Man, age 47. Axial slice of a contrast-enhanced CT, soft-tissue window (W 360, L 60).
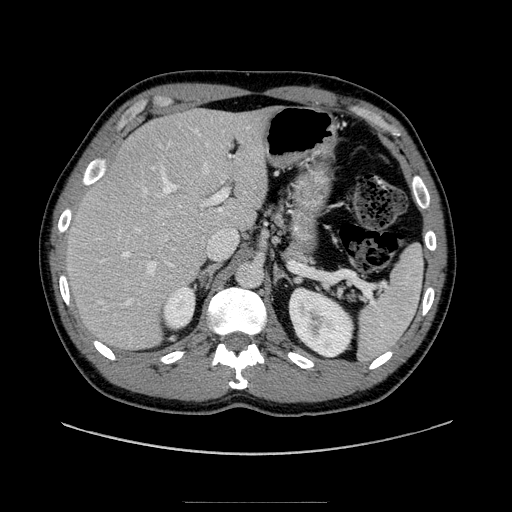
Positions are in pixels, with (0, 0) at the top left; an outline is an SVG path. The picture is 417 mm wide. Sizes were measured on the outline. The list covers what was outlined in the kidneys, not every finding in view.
FINDINGS:
1. The picture shows the right kidney, 39 mm in long axis, mean 160 HU; outline M181 286H189L192 288L195 297L192 318L180 329H169L163 320V307L169 296Z.
2. Left kidney: 65 mm in long axis, averaging 160 HU; outline M301 287L328 297L351 316L354 327L350 342L343 352L333 356H324L311 350L298 338L288 309L289 299L295 289Z.